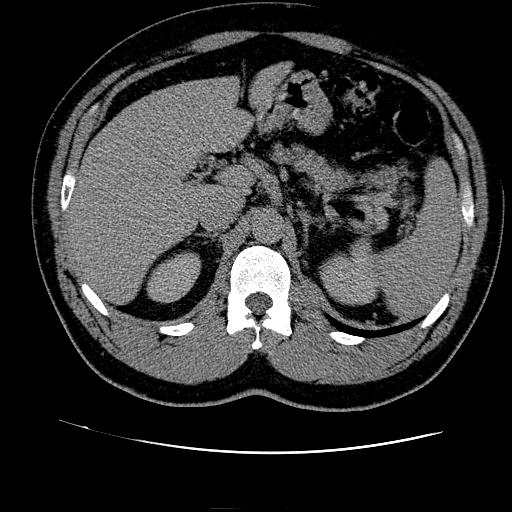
TECHNIQUE: Axial slice of a delayed-phase CT, soft-tissue window (W 300, L 70), mean of 5 thin slices.
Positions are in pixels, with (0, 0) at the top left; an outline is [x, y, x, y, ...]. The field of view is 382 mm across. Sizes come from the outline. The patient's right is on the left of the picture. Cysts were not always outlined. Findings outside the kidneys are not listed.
FINDINGS:
1. The right kidney is seen (49 mm in long axis, averaging 85 HU); outline [183, 252, 198, 254, 199, 273, 185, 296, 168, 303, 149, 298, 147, 284, 159, 263].
2. The left kidney is seen (59 mm in long axis, mean 75 HU); outline [368, 229, 371, 231, 371, 256, 378, 282, 376, 297, 371, 302, 361, 305, 343, 304, 327, 292, 320, 276, 320, 266, 339, 252, 348, 253, 351, 244].